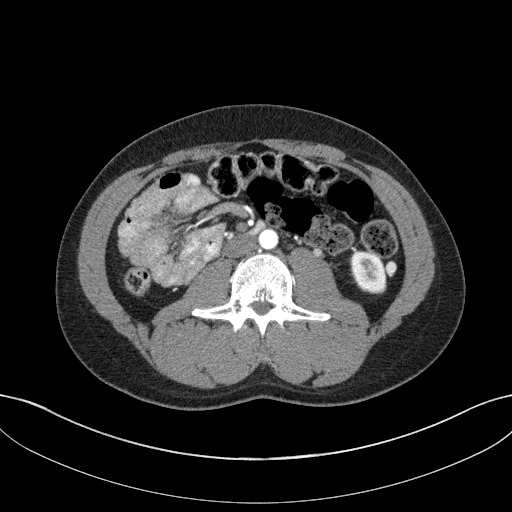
Axial slice of a contrast-enhanced CT (arterial phase), soft-tissue window.
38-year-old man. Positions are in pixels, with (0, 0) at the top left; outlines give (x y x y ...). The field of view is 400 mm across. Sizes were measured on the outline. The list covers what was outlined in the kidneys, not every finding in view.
The left kidney is seen (39 × 26 mm); outline (354 252 370 252 376 254 380 257 383 264 386 277 385 289 382 292 371 293 362 290 357 285 351 274 350 259).